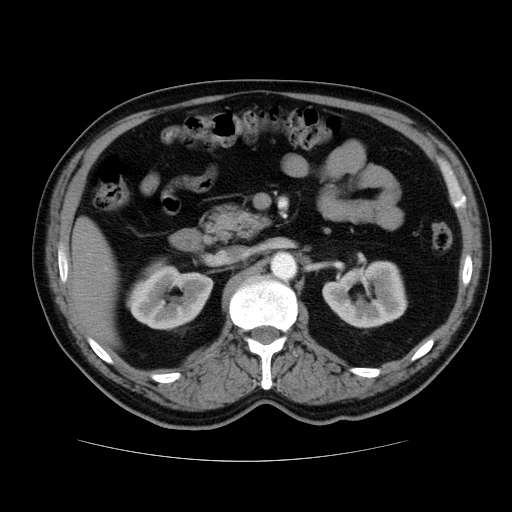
Picture 1: Axial slice of a contrast-enhanced CT, soft-tissue window.
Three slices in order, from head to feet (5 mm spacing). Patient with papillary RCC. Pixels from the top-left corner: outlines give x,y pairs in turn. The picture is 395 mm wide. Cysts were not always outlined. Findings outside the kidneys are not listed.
The right kidney is seen (7.0 × 5.5 cm); outline (158,259,164,259,181,273,197,272,204,274,213,283,210,294,198,315,191,321,167,330,154,329,138,321,126,304,127,295,133,284,140,278,145,267). The picture shows the left kidney, 6.6 × 5.3 cm; outline (377,261,394,263,401,275,406,305,401,316,391,321,368,328,353,326,332,311,322,294,326,282,334,280,355,267,366,267,371,262).
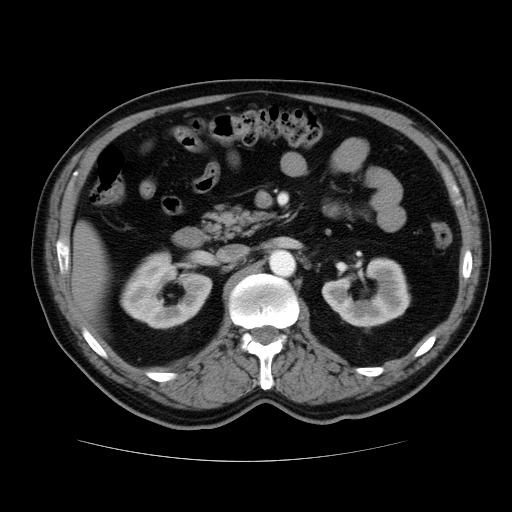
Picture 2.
Right kidney: 7.3 × 5.9 cm; outline (165,251,172,262,179,262,190,271,207,276,212,285,203,304,191,319,170,328,158,329,128,315,121,304,125,282,144,259). Left kidney: 6.8 × 5.4 cm; outline (374,259,387,259,399,264,409,302,401,315,369,327,352,325,332,310,322,294,325,283,355,273,358,268,365,270,367,264).
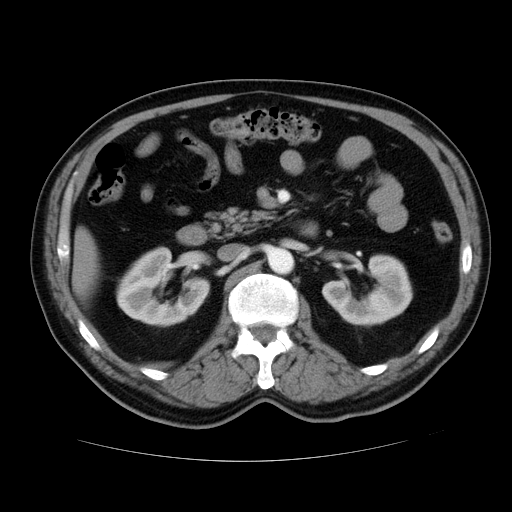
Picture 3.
The picture shows the right kidney, 7.3 cm in long axis; outline (158,247,170,250,172,261,178,259,192,267,186,278,196,276,207,279,209,284,208,294,195,312,181,322,163,327,127,316,117,300,119,281,131,263). The picture shows the left kidney, 7.0 × 5.5 cm; outline (375,255,387,255,398,259,406,271,412,295,401,313,384,322,367,326,352,324,342,319,323,296,323,285,338,279,342,274,348,279,353,296,359,299,371,290,376,281,366,272,358,272,357,267,361,264,366,269,369,259).